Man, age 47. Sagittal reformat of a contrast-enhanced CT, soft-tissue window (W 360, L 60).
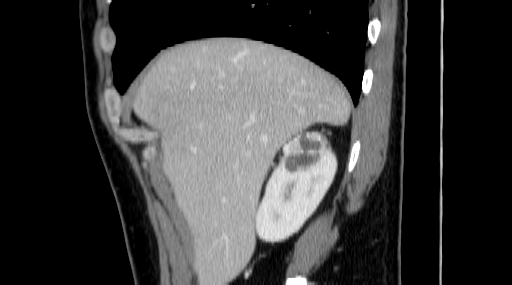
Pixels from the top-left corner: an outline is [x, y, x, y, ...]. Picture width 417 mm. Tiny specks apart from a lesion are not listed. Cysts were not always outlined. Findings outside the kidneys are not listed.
Right kidney: about 175 HU; outline [324, 141, 326, 141, 337, 163, 327, 192, 313, 213, 293, 235, 283, 241, 273, 243, 263, 241, 257, 234, 255, 218, 267, 181, 283, 154, 284, 168, 292, 174, 320, 161]. The region outlined for the tumor in the right kidney is seen; outline [302, 132, 318, 132, 323, 143, 323, 151, 320, 161, 307, 168, 298, 169, 292, 173, 286, 170, 283, 149, 287, 141].
The tumor in the right kidney proved to be renal cell carcinoma of the clear cell type.